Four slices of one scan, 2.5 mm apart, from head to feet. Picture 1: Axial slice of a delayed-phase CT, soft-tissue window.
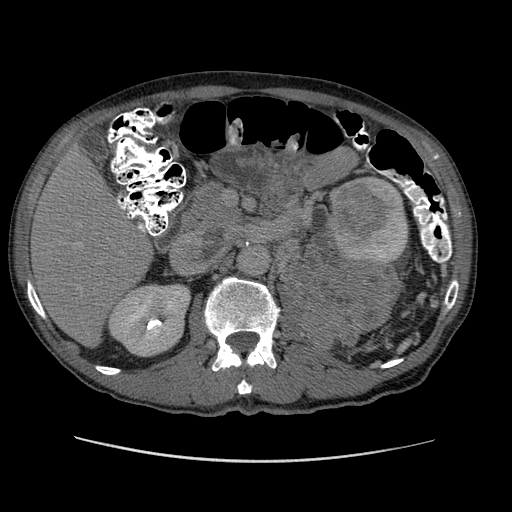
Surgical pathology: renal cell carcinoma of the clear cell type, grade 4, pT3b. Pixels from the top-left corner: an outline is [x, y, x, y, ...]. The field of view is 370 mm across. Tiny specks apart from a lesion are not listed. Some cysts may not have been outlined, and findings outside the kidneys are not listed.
FINDINGS:
1. The right kidney is seen (66 × 51 mm); outline [148, 284, 185, 285, 190, 292, 184, 330, 179, 340, 169, 350, 154, 356, 138, 356, 110, 335, 108, 327, 110, 314, 115, 304, 131, 291].
2. A mass in the left kidney is seen (119 mm in long axis); outline [346, 186, 361, 187, 384, 201, 386, 205, 386, 218, 384, 225, 366, 244, 346, 248, 355, 256, 393, 262, 403, 282, 403, 288, 390, 318, 381, 326, 360, 334, 353, 346, 345, 346, 336, 341, 330, 347, 323, 347, 314, 343, 304, 329, 301, 312, 284, 294, 280, 274, 287, 260, 300, 256, 302, 245, 309, 237, 310, 226, 302, 224, 305, 216, 310, 214, 315, 222, 322, 222, 330, 211, 329, 194, 332, 189].
3. The left kidney is seen; outline [373, 176, 382, 178, 400, 191, 408, 223, 408, 237, 403, 252, 395, 261, 356, 255, 349, 251, 347, 247, 365, 244, 384, 226, 387, 206, 365, 187, 337, 187, 358, 177].
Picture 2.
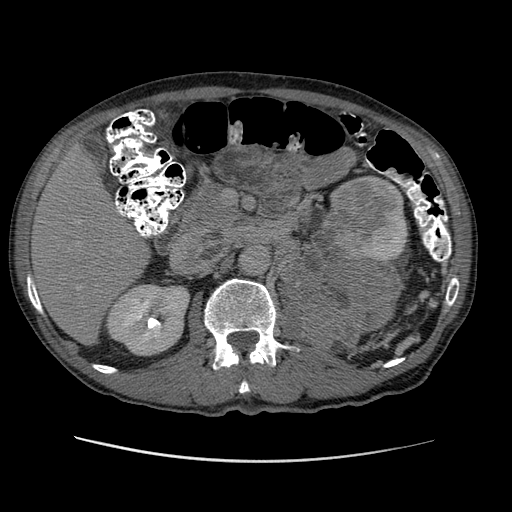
FINDINGS:
1. Right kidney: 65 × 52 mm; outline [140, 284, 182, 285, 189, 293, 182, 334, 171, 347, 155, 355, 143, 356, 131, 353, 111, 337, 107, 319, 112, 306, 122, 295].
2. A mass in the left kidney is seen (121 × 88 mm); outline [342, 186, 365, 186, 383, 196, 388, 209, 385, 224, 377, 232, 368, 250, 370, 254, 385, 259, 399, 257, 396, 262, 399, 264, 399, 270, 405, 284, 396, 302, 394, 316, 386, 325, 377, 330, 361, 335, 354, 347, 348, 348, 336, 343, 329, 348, 325, 348, 314, 344, 302, 325, 302, 313, 299, 309, 285, 294, 281, 273, 287, 260, 299, 256, 302, 242, 307, 239, 312, 229, 328, 211, 330, 193, 335, 188].
3. The left kidney is seen; outline [371, 175, 384, 178, 400, 190, 408, 233, 400, 256, 385, 258, 368, 250, 387, 221, 389, 209, 385, 198, 365, 185, 339, 185, 356, 177].
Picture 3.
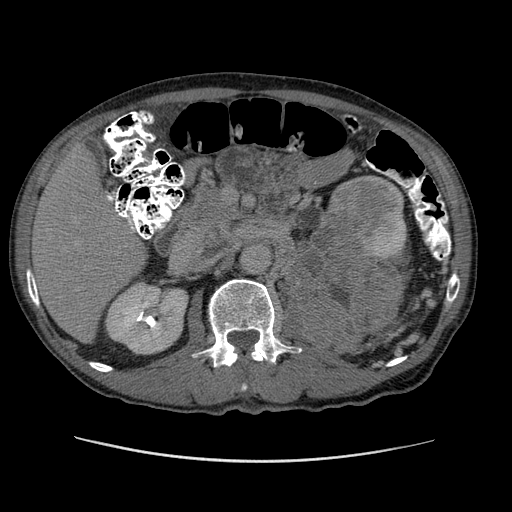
FINDINGS:
1. Right kidney: 64 × 54 mm; outline [137, 281, 157, 285, 162, 289, 176, 287, 185, 290, 188, 298, 180, 337, 167, 349, 152, 354, 136, 354, 111, 339, 105, 325, 106, 315, 112, 302].
2. Mass in the left kidney: 124 × 91 mm; outline [344, 183, 361, 183, 381, 191, 389, 207, 386, 221, 378, 232, 377, 249, 389, 254, 405, 247, 411, 274, 399, 311, 402, 325, 382, 340, 366, 336, 356, 349, 341, 353, 315, 345, 306, 337, 300, 312, 287, 295, 283, 268, 287, 260, 295, 256, 298, 241, 310, 235, 320, 213, 327, 207, 335, 187].
3. The picture shows the left kidney, outline [375, 175, 385, 178, 400, 189, 404, 200, 403, 216, 406, 225, 404, 246, 389, 253, 378, 250, 379, 232, 385, 225, 390, 211, 388, 200, 381, 191, 371, 184, 345, 182, 357, 176].
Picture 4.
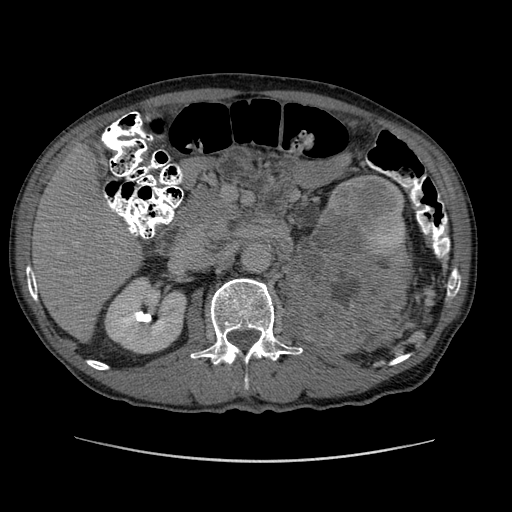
FINDINGS:
1. The right kidney is seen (63 × 55 mm); outline [140, 277, 147, 278, 162, 291, 180, 291, 186, 299, 180, 334, 166, 348, 144, 354, 133, 352, 116, 343, 108, 336, 104, 322, 113, 298, 134, 279].
2. A mass in the left kidney is seen (126 × 92 mm); outline [365, 181, 379, 187, 389, 202, 390, 212, 381, 232, 383, 242, 393, 245, 405, 241, 412, 254, 413, 276, 407, 292, 407, 306, 411, 318, 416, 325, 395, 338, 390, 347, 374, 349, 363, 347, 354, 352, 337, 353, 327, 347, 318, 346, 305, 337, 302, 313, 294, 297, 290, 294, 284, 267, 295, 255, 297, 241, 309, 234, 333, 188, 344, 182].
3. The picture shows the left kidney, outline [362, 175, 378, 175, 398, 187, 404, 199, 404, 241, 393, 244, 383, 242, 382, 231, 391, 211, 384, 191, 371, 181, 347, 180].